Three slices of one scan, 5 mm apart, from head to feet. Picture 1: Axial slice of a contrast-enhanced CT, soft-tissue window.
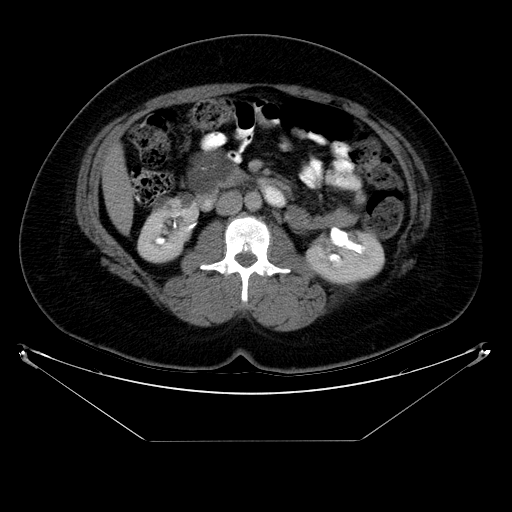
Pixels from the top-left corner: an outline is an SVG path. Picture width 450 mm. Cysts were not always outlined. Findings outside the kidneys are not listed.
[{"finding": "right kidney", "details": "6.3 cm in long axis", "outline": "M176 201H181L185 207H192L197 214L189 240L177 258L156 264L145 260L138 254L137 243L152 212Z"}, {"finding": "left kidney", "details": "7.1 × 4.9 cm", "outline": "M332 228L361 230L373 234L380 242L385 261L375 276L361 282L341 284L329 282L318 276L306 260V250L317 236Z"}]
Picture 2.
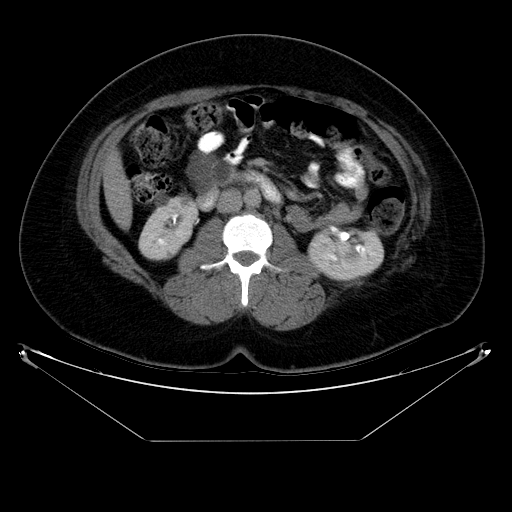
[{"finding": "right kidney", "details": "6.0 × 4.0 cm", "outline": "M170 201H178L190 207L195 213L194 223L188 241L171 258L160 261L150 260L143 256L138 242L145 225L155 209Z"}, {"finding": "left kidney", "details": "6.9 cm in long axis", "outline": "M334 225L375 232L380 239L384 256L381 265L368 276L337 281L318 272L309 259L307 248L317 231Z"}]
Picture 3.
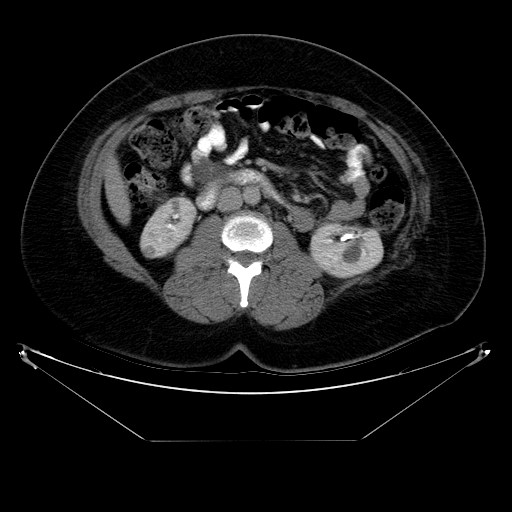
[{"finding": "right kidney", "details": "5.8 × 3.7 cm", "outline": "M169 201L183 203L189 207L194 216L189 235L172 253L163 257L152 258L146 256L140 243L143 229L156 209Z"}, {"finding": "left kidney", "details": "6.5 cm in long axis", "outline": "M326 223H357L378 231L383 255L381 262L369 271L346 278L332 276L312 258V235L318 227Z"}]